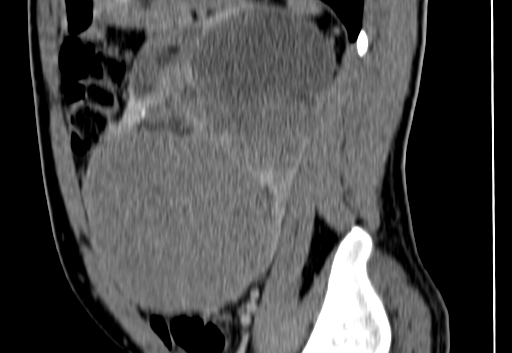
TECHNIQUE: Contrast-enhanced CT (delayed phase), sagittal reformat, soft-tissue window (W 300, L 70).
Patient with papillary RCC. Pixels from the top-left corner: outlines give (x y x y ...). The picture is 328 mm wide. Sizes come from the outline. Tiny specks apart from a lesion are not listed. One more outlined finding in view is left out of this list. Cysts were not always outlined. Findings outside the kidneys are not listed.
FINDINGS: The left kidney is seen (averaging 115 HU); outline (130 98 136 103 139 101 151 100 151 102 146 105 143 113 138 113 134 121 128 121 126 119 125 114).